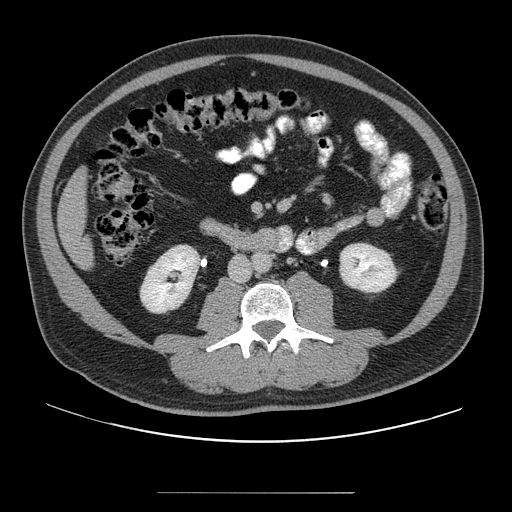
Picture 1: Contrast-enhanced CT, axial slice, soft-tissue window (W 400, L 40).
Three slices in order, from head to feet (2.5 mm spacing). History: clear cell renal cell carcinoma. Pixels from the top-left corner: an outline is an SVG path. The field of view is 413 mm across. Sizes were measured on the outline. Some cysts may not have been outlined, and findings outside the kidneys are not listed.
The picture shows the right kidney, 64 mm in long axis, averaging 155 HU; outline M174 245H190L199 255L200 265L189 296L174 310L164 313L148 311L140 300V286L149 267Z. The left kidney is seen (51 × 39 mm, about 155 HU); outline M355 243H365L387 251L398 271L395 281L385 290L376 293H365L343 284L338 270L339 254L342 248Z.
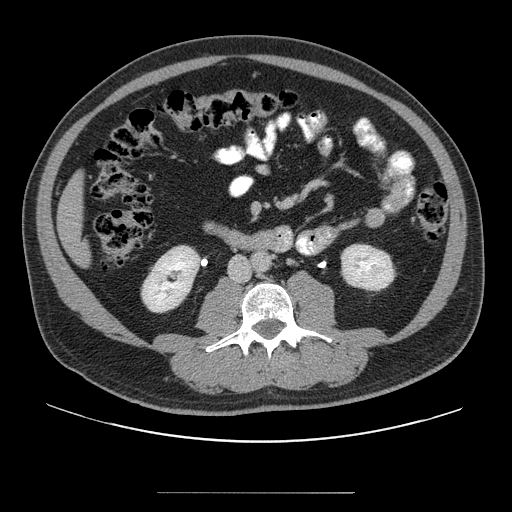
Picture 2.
Right kidney: 62 mm in long axis, averaging 155 HU; outline M174 246H191L200 257V265L189 293L174 309L163 312L149 311L142 302L140 289L153 263Z. Left kidney: 48 mm in long axis, mean 155 HU; outline M365 244L389 254L396 272L394 279L379 291H367L347 284L340 273L342 250L349 245Z.
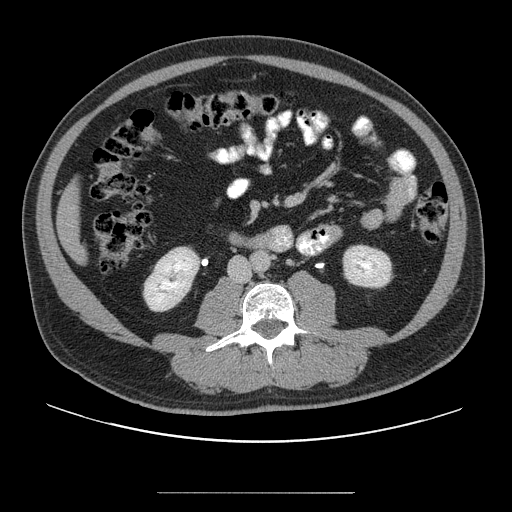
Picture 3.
The picture shows the right kidney, 60 × 36 mm, about 155 HU; outline M175 247L191 248L200 258V264L190 290L176 306L168 310H150L142 292L143 284L154 264Z. The picture shows the left kidney, 45 × 36 mm, averaging 150 HU; outline M351 245H367L383 251L389 257L391 264L392 276L390 282L378 288L350 284L343 274L342 259L344 251Z.